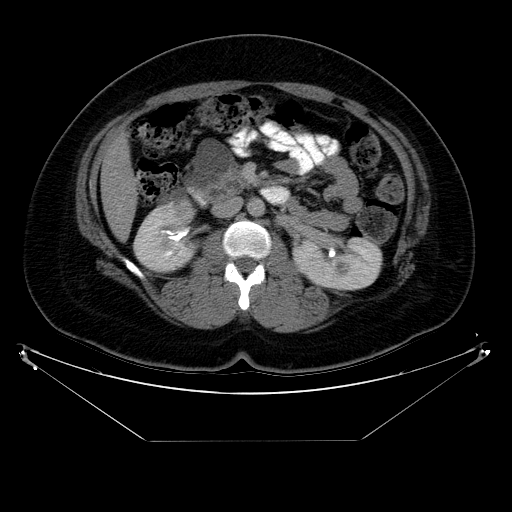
Picture 1: Axial slice of a contrast-enhanced CT, soft-tissue window.
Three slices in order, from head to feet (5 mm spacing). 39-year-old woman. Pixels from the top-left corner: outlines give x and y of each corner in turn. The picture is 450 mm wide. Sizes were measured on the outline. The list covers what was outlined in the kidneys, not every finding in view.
[{"finding": "right kidney", "details": "6.9 cm in long axis", "outline": "<outline>169 201 188 202 194 214 192 227 186 237 194 243 193 257 183 267 171 272 149 270 138 262 134 253 138 230 156 207</outline>"}, {"finding": "left kidney", "details": "8.1 × 5.0 cm", "outline": "<outline>320 232 339 235 347 239 354 236 363 237 380 248 381 269 375 282 364 288 353 290 326 288 311 282 298 270 294 263 292 248 302 239</outline>"}]
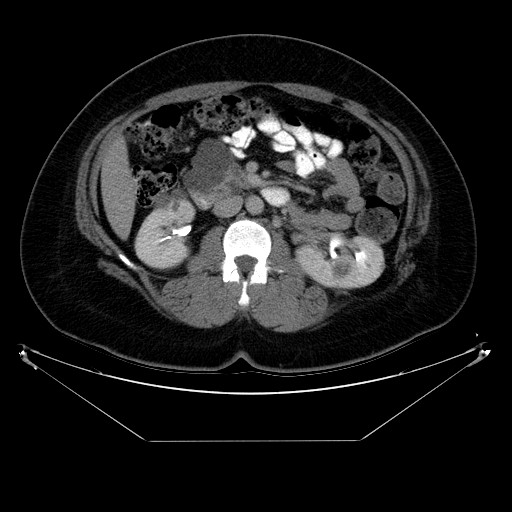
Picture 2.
[{"finding": "right kidney", "details": "6.7 × 4.9 cm", "outline": "<outline>186 201 194 211 190 228 187 227 189 252 187 258 177 266 161 270 143 264 137 257 135 245 149 213 168 202</outline>"}, {"finding": "left kidney", "details": "8.2 × 5.0 cm", "outline": "<outline>343 232 349 237 366 236 374 240 382 249 385 266 375 282 363 287 329 288 306 275 295 259 294 252 296 248 321 233</outline>"}]
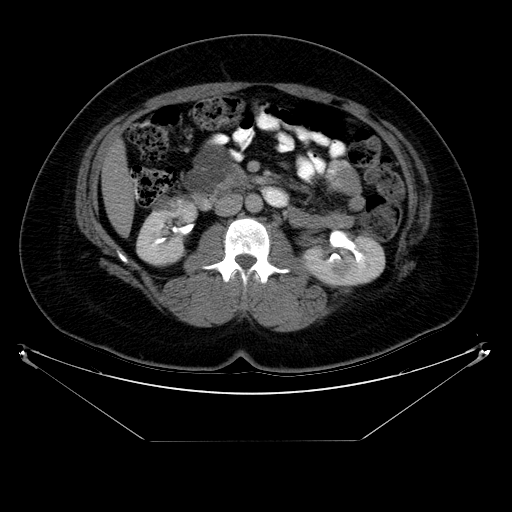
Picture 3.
[{"finding": "right kidney", "details": "6.5 × 4.6 cm", "outline": "<outline>177 201 183 201 193 207 195 217 186 227 189 232 182 258 173 264 159 267 148 264 138 257 136 249 137 240 150 213 165 209</outline>"}, {"finding": "left kidney", "details": "7.5 cm in long axis", "outline": "<outline>331 230 348 230 369 236 379 242 385 255 385 266 381 275 370 282 351 286 332 286 312 276 307 270 301 255 314 239 322 236 327 237</outline>"}]